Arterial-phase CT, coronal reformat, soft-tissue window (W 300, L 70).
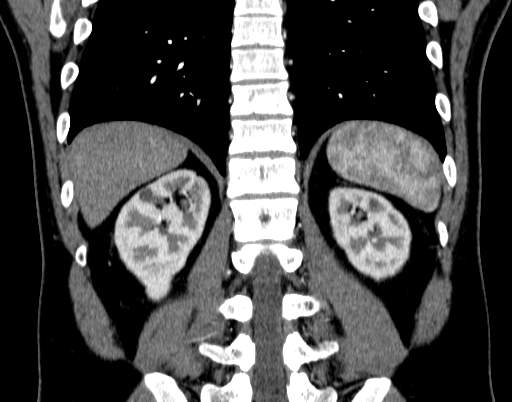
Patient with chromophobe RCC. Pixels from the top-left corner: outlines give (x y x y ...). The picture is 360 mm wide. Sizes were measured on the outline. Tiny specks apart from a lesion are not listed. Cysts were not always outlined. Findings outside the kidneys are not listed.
- Right kidney: 9.7 × 6.0 cm; outline (178 169 190 169 205 179 210 192 210 203 204 228 189 251 185 265 173 277 166 296 161 300 150 300 139 280 119 258 113 238 115 222 120 209 138 190 140 199 149 202 154 195 151 190 145 186 166 173)
- Left kidney: 7.5 × 4.9 cm; outline (337 186 369 190 384 196 404 217 411 233 410 249 405 263 394 275 373 279 352 266 333 233 328 211 328 197 331 190)